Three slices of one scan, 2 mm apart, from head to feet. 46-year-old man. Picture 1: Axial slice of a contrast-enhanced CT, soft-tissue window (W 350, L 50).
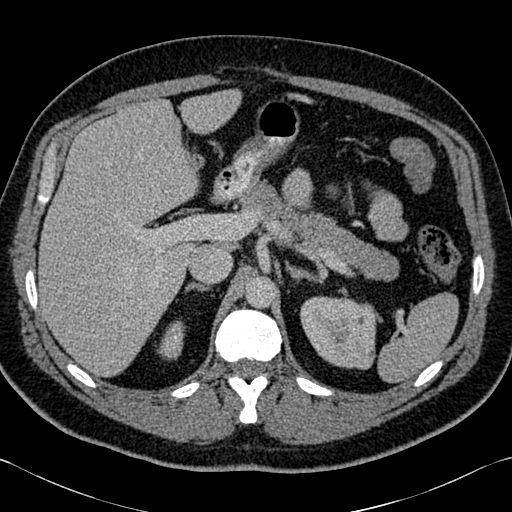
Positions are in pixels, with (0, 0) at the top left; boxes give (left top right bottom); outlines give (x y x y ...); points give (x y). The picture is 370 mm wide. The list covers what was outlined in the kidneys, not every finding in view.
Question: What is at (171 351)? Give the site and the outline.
Answer: Right kidney, 30 × 17 mm, mean 75 HU; outline (176 321 181 321 185 327 183 344 180 355 174 359 163 358 157 351 160 346 163 335 167 327 171 323).
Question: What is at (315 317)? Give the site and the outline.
Answer: Left kidney, 67 mm in long axis, mean 90 HU; outline (313 297 350 299 372 305 376 318 375 350 367 353 369 357 375 356 372 365 365 368 339 366 318 355 301 323 300 310 303 302).
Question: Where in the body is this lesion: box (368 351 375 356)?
Answer: Left renal cyst, 6 × 5 mm.
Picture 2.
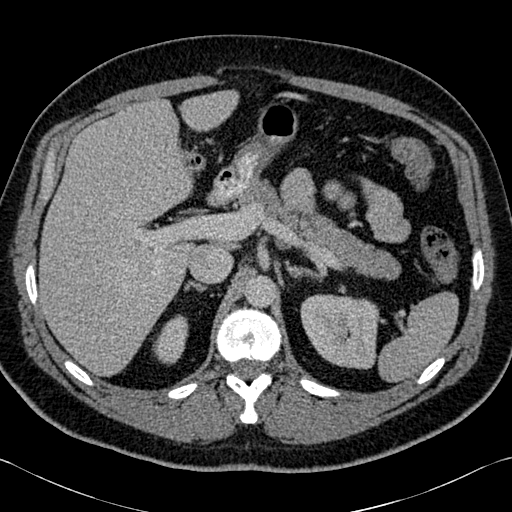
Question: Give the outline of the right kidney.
Answer: Outline (176 314 181 314 187 319 188 325 184 349 175 362 163 363 154 353 154 342 163 325), 38 × 22 mm, about 90 HU.
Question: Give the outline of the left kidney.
Answer: Outline (314 295 362 298 375 303 379 316 374 364 367 368 341 366 324 359 314 349 303 327 300 311 302 302), 68 × 54 mm, mean 90 HU.
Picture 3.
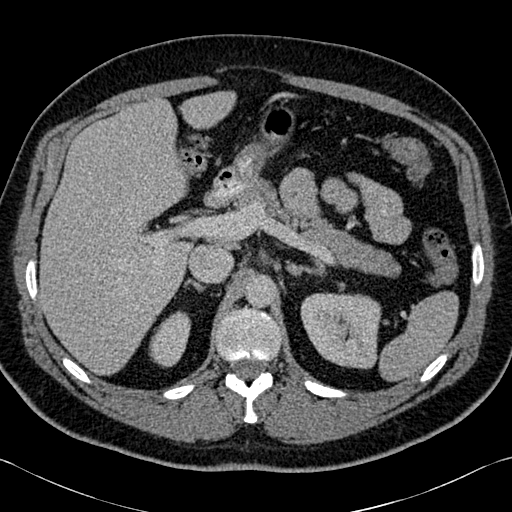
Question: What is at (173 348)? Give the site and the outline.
Answer: Right kidney, 42 × 25 mm, mean 100 HU; outline (177 311 185 312 190 322 185 349 174 364 164 366 150 356 150 341 170 314).
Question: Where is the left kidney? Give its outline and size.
Answer: Outline (315 294 360 295 378 303 380 317 374 365 366 368 339 365 322 357 313 346 301 318 302 301), 69 mm in long axis, about 90 HU.